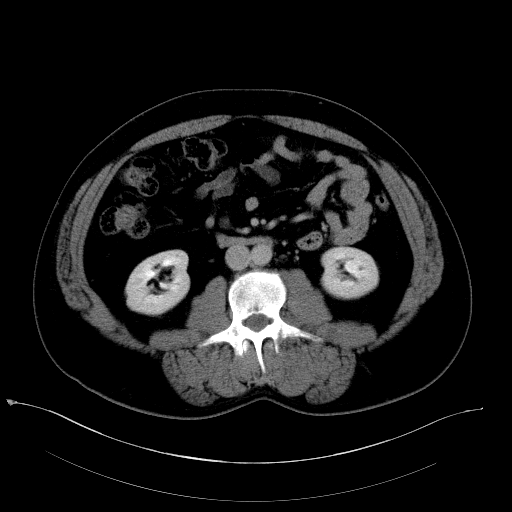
Picture 1: Contrast-enhanced CT, axial slice, soft-tissue window.
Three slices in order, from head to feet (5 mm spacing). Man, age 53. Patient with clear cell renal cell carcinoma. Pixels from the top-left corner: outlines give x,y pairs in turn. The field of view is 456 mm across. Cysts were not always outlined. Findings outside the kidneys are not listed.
The picture shows the right kidney, 7.2 × 5.1 cm; outline (176,248,184,250,189,259,187,270,190,282,189,290,183,300,157,316,131,311,126,305,124,291,126,281,136,264,153,254). The left kidney is seen (5.8 cm in long axis); outline (340,246,365,251,374,259,378,268,378,284,367,294,355,299,340,299,328,294,320,284,323,273,321,254,329,248).
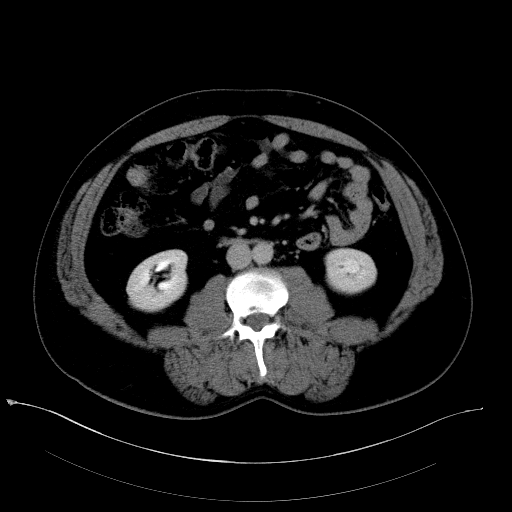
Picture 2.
The right kidney is seen (6.9 × 4.8 cm); outline (177,248,183,250,187,256,185,270,188,281,183,295,160,311,147,312,131,307,128,302,126,283,136,264,163,250). The left kidney is seen (5.1 cm in long axis); outline (335,248,354,248,369,254,376,269,374,284,351,295,333,290,325,279,323,259,325,255).
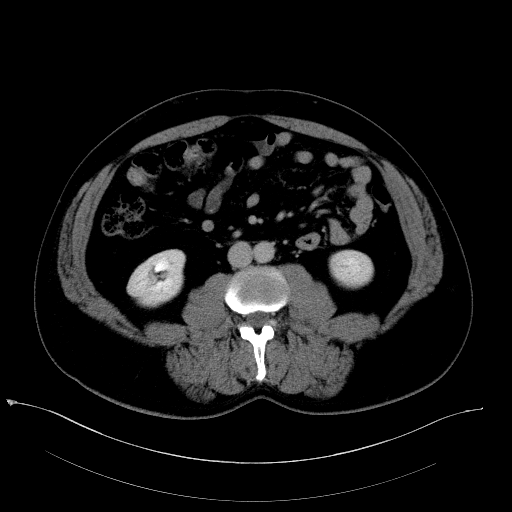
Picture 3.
The right kidney is seen (6.3 × 4.4 cm); outline (170,248,181,250,185,255,183,285,178,295,159,306,146,307,138,305,126,291,131,272,152,254). The picture shows the left kidney, 4.4 × 3.5 cm; outline (344,249,354,249,366,254,373,264,374,271,372,278,367,284,355,289,339,285,329,272,328,259,330,255).